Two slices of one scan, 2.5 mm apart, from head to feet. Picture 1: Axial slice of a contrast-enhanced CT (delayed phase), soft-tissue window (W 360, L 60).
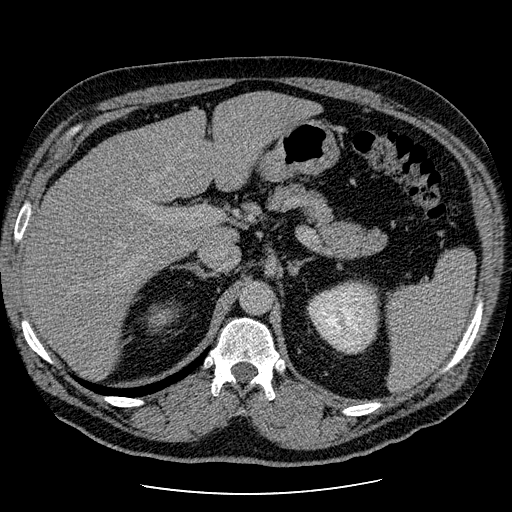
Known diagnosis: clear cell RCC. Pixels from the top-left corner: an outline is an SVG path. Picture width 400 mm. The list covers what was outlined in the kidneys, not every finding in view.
Right kidney: 28 × 21 mm, averaging 35 HU; outline M167 302H172V305L178 309V316L170 323L163 325L160 329L156 331H152L149 328L147 320V317L151 314L149 310L150 307L155 304L170 307L171 305Z. The left kidney is seen (60 × 58 mm, about 125 HU); outline M350 280L370 283L376 288L379 319L375 338L364 351L356 353H344L326 342L309 319L306 307L314 295Z.
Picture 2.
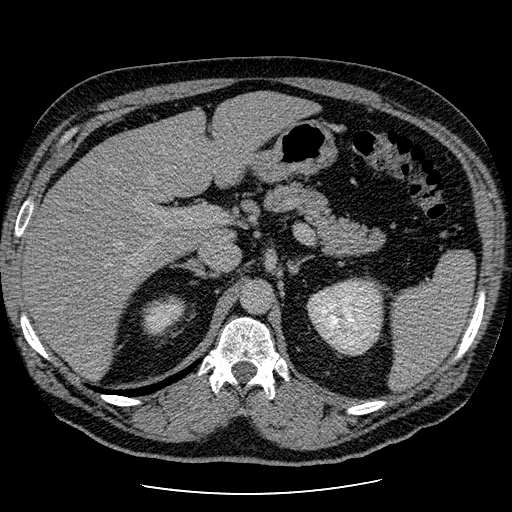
Right kidney: 39 × 26 mm, mean 95 HU; outline M170 296L183 300L185 306L180 321L168 327L162 334L152 335L144 331L142 314L143 308L147 303L154 300H165Z. The left kidney is seen (63 mm in long axis, averaging 125 HU); outline M351 278H370L382 287L383 319L380 334L372 347L361 354L341 353L330 347L319 334L308 316L306 304L310 296L325 287Z.